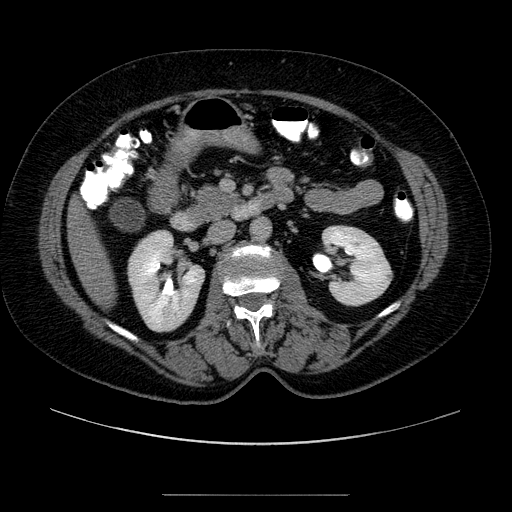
Picture 1: Contrast-enhanced CT (delayed phase), axial slice, soft-tissue window.
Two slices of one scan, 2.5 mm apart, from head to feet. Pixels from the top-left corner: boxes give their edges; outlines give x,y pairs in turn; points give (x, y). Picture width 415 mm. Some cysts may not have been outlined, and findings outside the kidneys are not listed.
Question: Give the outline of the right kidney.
Answer: Outline (156,230,169,230,173,236,175,245,184,251,192,263,204,269,204,281,191,314,178,328,168,331,155,331,146,326,134,303,127,276,128,259,133,247,147,233), 83 × 63 mm.
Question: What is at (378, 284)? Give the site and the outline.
Answer: Left kidney, 71 mm in long axis; outline (345,225,363,230,372,236,382,249,392,273,385,291,377,298,359,305,348,305,335,300,329,291,328,279,319,278,317,275,321,264,319,253,322,249,321,236,323,230,329,226).
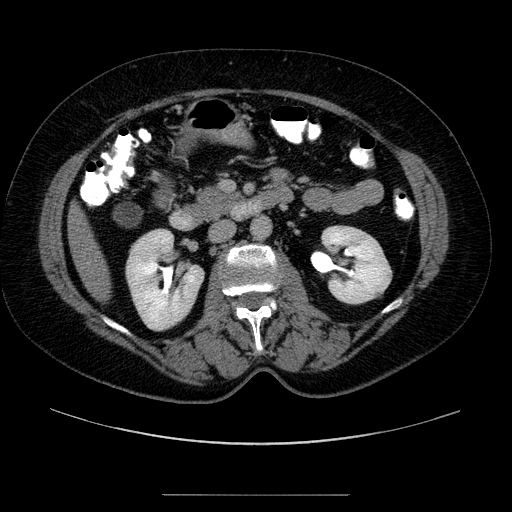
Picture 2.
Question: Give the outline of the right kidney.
Answer: Outline (155,229,170,230,174,236,174,248,179,251,180,256,189,259,204,271,204,279,189,314,175,326,163,330,148,328,143,323,131,300,125,276,125,265,131,243,144,233), 83 × 65 mm.
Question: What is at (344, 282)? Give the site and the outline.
Answer: Left kidney, 71 × 57 mm; outline (343,225,363,230,378,242,392,275,387,288,383,292,376,292,375,298,364,303,343,303,329,291,328,280,320,273,322,260,319,251,322,248,322,231,330,226).
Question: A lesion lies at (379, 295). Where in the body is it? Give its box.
Answer: Cyst in the middle part of the left kidney, 7 × 6 mm; box (left=375, top=292, right=382, bottom=298).